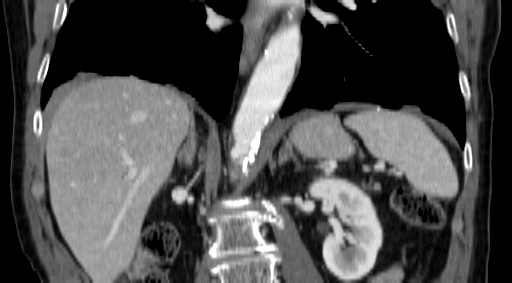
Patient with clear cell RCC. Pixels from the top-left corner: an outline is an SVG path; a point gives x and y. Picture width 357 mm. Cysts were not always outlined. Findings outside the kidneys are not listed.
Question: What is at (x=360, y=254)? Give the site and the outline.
Answer: Left kidney, 75 × 45 mm; outline M330 176L352 183L370 197L382 230L381 246L370 270L357 278L334 274L324 261L323 245L328 233L339 227H346L335 208L315 199L309 192V187L316 179Z.
Coronal reformat of a contrast-enhanced CT, soft-tissue window (W 450, L 110).